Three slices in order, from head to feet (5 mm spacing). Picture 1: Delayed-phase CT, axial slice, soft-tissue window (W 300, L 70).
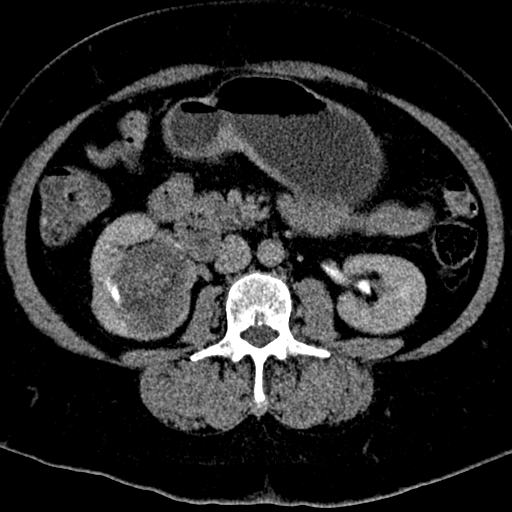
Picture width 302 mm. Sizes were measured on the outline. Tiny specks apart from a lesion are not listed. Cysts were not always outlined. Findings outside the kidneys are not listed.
- Right kidney: averaging 85 HU
- Right renal mass: 65 mm in long axis, mean 40 HU
- Left kidney: 56 × 50 mm, averaging 85 HU
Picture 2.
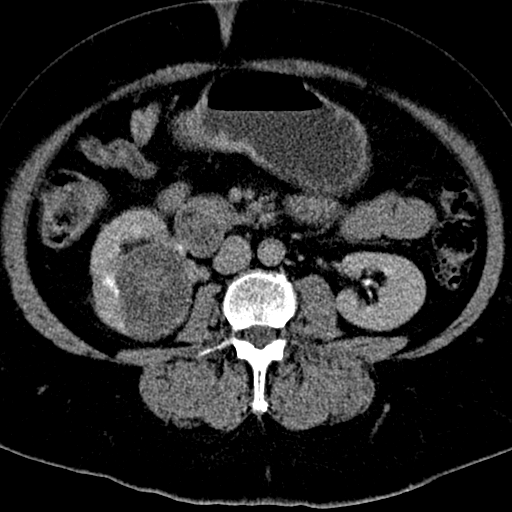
- Right kidney: averaging 85 HU
- Right renal mass: 63 × 52 mm, about 35 HU
- Left kidney: 55 mm in long axis, about 90 HU
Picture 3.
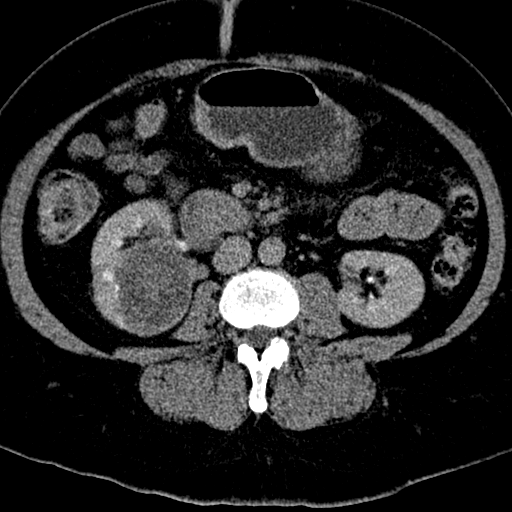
- Right kidney
- Right renal mass: 59 × 52 mm, mean 35 HU
- Left kidney: 54 mm in long axis, averaging 85 HU
The right renal mass proved to be clear cell RCC.